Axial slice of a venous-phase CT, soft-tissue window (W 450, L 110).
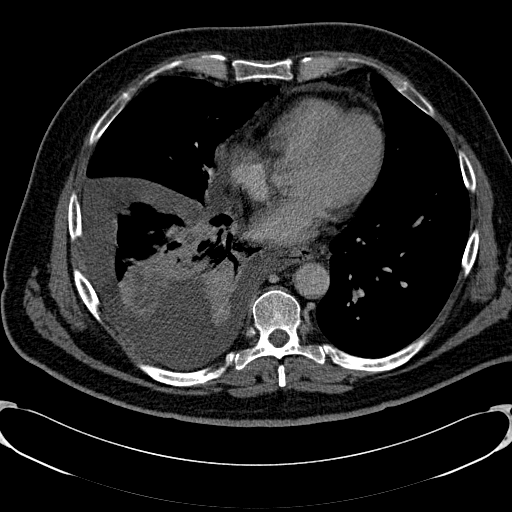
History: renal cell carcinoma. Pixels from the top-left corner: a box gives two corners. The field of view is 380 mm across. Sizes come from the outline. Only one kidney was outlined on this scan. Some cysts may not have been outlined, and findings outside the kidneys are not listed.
A small part of the left kidney is seen; box x1=418 y1=220 x2=419 y2=221.